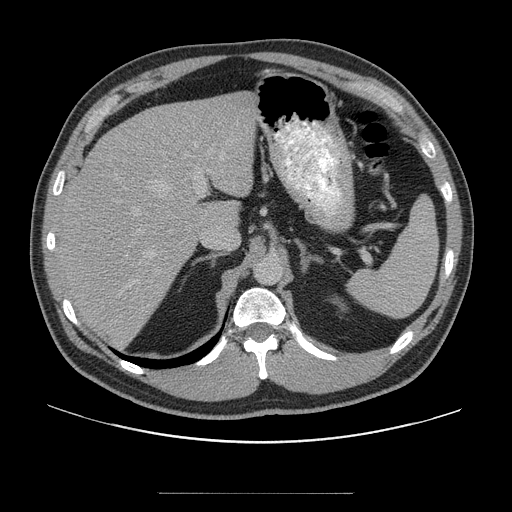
Picture 1: Axial slice of a contrast-enhanced CT, soft-tissue window (W 400, L 40).
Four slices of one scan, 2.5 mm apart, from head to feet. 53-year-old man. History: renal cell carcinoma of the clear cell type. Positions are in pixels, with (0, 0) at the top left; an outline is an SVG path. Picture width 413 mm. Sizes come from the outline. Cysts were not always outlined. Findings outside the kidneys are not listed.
- Left kidney: about 5 HU; outline M334 295L341 298L348 308L347 310L340 311L337 305L328 299Z
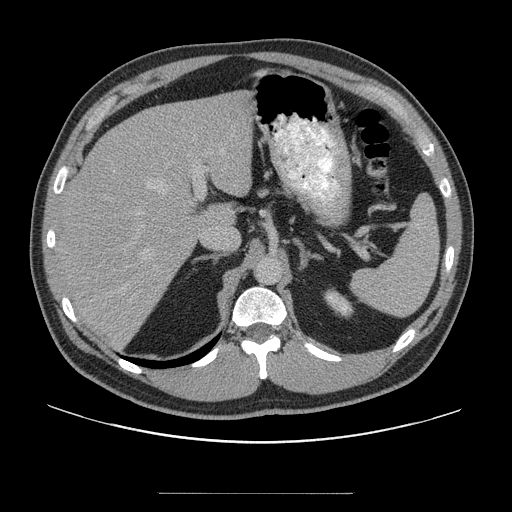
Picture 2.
- Left kidney: 29 × 16 mm, averaging 95 HU; outline M334 288L350 301L353 310L350 317L341 316L329 308L324 298V293L326 289Z
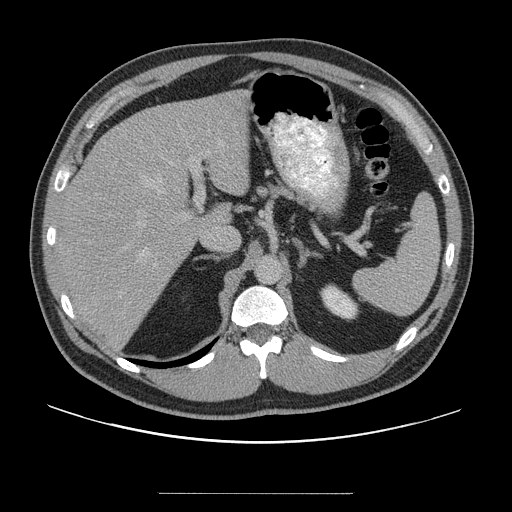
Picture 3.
- Left kidney: 36 mm in long axis, mean 130 HU; outline M330 284L336 285L357 302V315L352 319H345L328 311L320 295L321 288Z
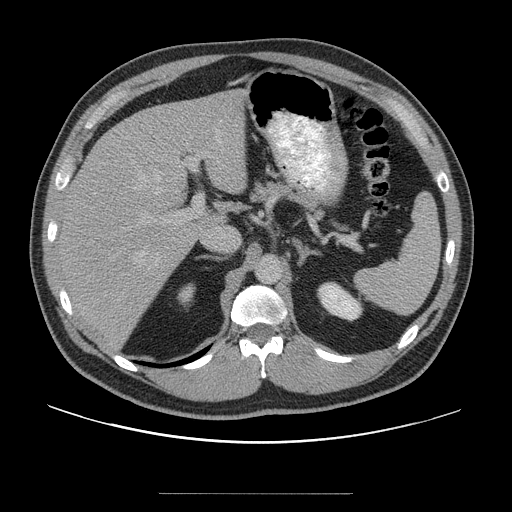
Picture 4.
| Finding | Details | Position |
|---|---|---|
| Right kidney | 21 mm in long axis, mean 60 HU | outline M190 283L195 285V289L190 305L185 307L179 303L177 295L179 288L183 285Z |
| Left kidney | 43 mm in long axis, averaging 135 HU | outline M328 281L336 282L341 285L352 296L361 300L363 306L362 314L358 318L350 321L326 311L316 295V289L318 285Z |